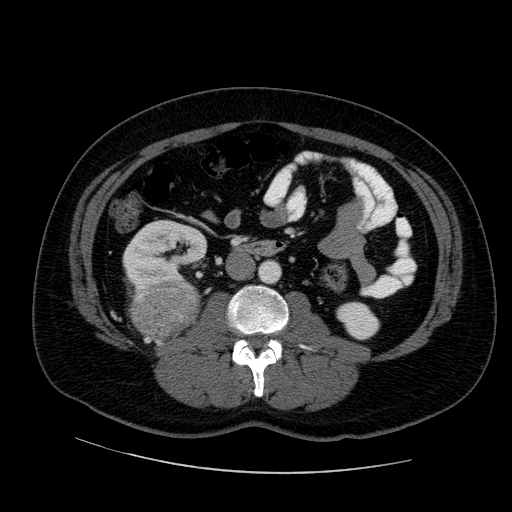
Picture 1: Axial slice of a contrast-enhanced CT, soft-tissue window.
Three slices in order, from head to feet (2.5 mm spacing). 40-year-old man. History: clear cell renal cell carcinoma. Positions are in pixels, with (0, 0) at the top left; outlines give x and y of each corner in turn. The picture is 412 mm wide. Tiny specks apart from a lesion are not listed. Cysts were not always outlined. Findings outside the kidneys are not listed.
FINDINGS:
1. Right kidney: 7.6 × 5.6 cm; <outline>159 219 168 219 195 227 204 234 207 249 200 264 194 268 188 265 179 270 187 281 160 281 144 287 133 296 133 286 122 265 122 254 133 236 144 225</outline>.
2. Region outlined for the tumor in the right kidney: <outline>160 282 190 283 197 289 200 298 195 322 180 334 160 341 142 335 136 330 129 312 134 295</outline>.
3. The left kidney is seen (3.8 × 2.6 cm); <outline>349 302 363 303 377 318 379 324 376 334 363 339 358 339 350 335 342 323 336 317 336 308</outline>.
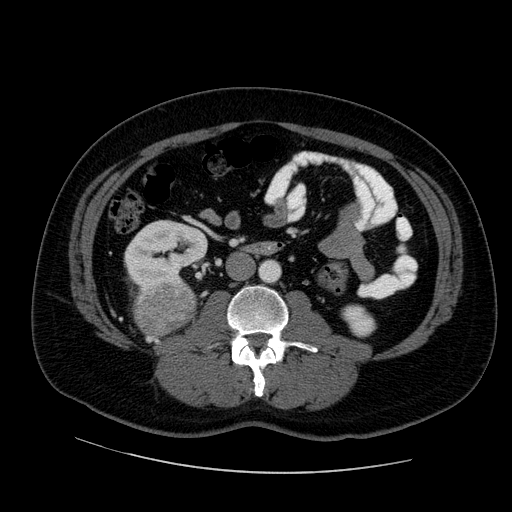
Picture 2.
FINDINGS:
1. The region outlined for the tumor in the right kidney is seen; <outline>164 282 188 284 196 296 197 307 195 318 185 326 162 337 143 335 132 316 131 308 135 297 146 289</outline>.
2. The right kidney is seen (7.5 × 5.8 cm); <outline>168 219 196 227 205 234 207 249 198 267 188 266 180 270 187 283 163 281 136 296 137 286 127 274 123 256 137 231 151 222</outline>.
3. The left kidney is seen (3.3 cm in long axis); <outline>351 304 357 304 363 306 375 320 376 327 375 331 371 334 362 337 352 335 350 332 347 323 341 319 340 316 340 310 345 306</outline>.
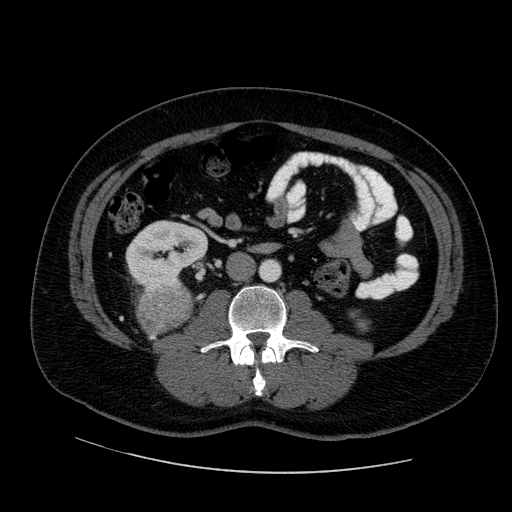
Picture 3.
FINDINGS:
1. Outer part of the region outlined for the tumor in the right kidney: <outline>161 284 185 286 192 296 193 308 189 319 181 326 163 334 146 335 135 315 135 307 140 295</outline>.
2. The right kidney is seen (7.1 × 5.7 cm); <outline>158 220 181 222 203 231 208 240 207 250 195 267 182 269 179 276 185 286 160 283 142 294 142 287 132 279 125 260 125 252 131 239 143 227</outline>.
3. The left kidney is seen; <outline>350 310 358 310 360 317 369 322 368 328 366 331 361 331 355 326 354 320 349 315</outline>.